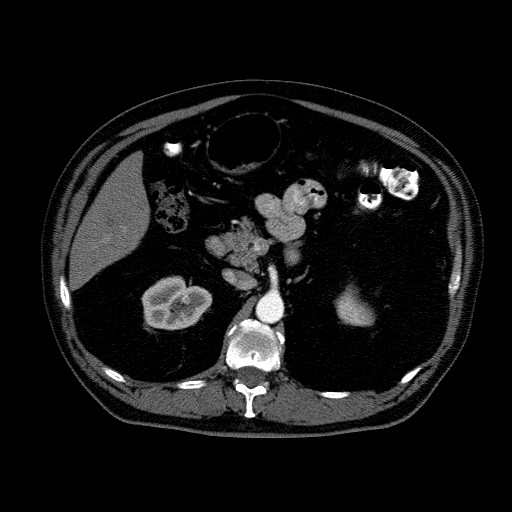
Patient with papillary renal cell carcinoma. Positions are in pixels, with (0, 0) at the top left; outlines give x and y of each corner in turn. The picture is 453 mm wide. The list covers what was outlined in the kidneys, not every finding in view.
[{"finding": "right kidney", "details": "64 × 48 mm", "outline": "<outline>179 275 187 286 202 287 211 295 212 299 208 308 196 323 173 330 157 328 146 324 144 319 142 295 162 278</outline>"}, {"finding": "left kidney", "details": "40 × 27 mm", "outline": "<outline>350 285 355 287 359 299 367 303 370 308 372 309 374 315 374 320 372 324 368 325 348 324 345 323 338 317 335 305 335 300 347 286</outline>"}]
Contrast-enhanced CT, axial slice, soft-tissue window (W 400, L 90).